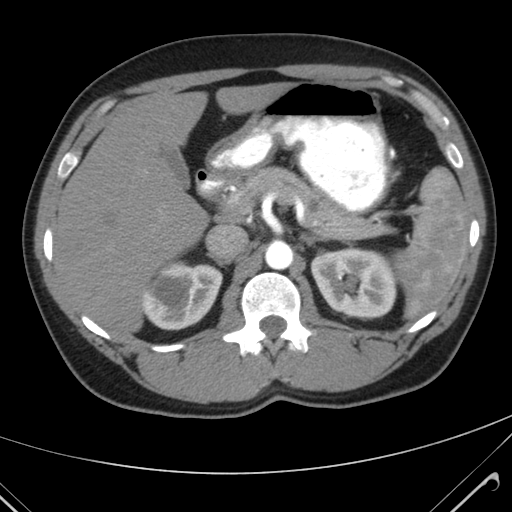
Axial slice of a contrast-enhanced CT (arterial phase), soft-tissue window (W 400, L 40), mean of 3 thin slices.
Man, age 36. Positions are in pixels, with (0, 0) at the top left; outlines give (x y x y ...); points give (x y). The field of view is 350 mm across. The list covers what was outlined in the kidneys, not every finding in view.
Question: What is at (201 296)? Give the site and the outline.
Answer: Right kidney, 6.0 × 4.4 cm; outline (179 261 188 265 207 264 221 272 222 281 209 311 198 322 179 329 164 329 151 323 147 317 143 305 143 295 159 272 168 264).
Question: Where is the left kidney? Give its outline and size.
Answer: Outline (343 249 379 253 391 270 395 286 391 309 374 317 350 316 336 311 319 290 310 267 316 256 323 257 327 252), 6.3 × 4.8 cm.